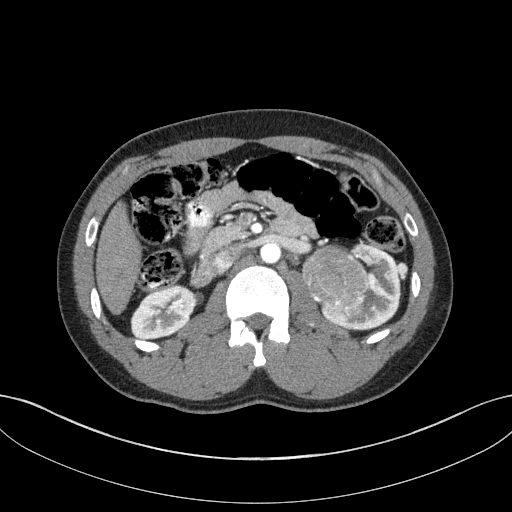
Picture 1: Arterial-phase CT, axial slice, soft-tissue window.
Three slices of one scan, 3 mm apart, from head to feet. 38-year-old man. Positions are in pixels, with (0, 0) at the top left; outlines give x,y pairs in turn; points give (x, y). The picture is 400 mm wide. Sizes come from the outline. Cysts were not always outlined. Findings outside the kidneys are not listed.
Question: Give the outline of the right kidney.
Answer: Outline (177,285,193,293,195,305,187,322,177,330,155,338,133,335,131,323,133,313,145,297), 57 mm in long axis.
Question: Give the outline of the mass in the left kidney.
Answer: Outline (328,245,344,248,363,267,366,287,358,314,346,315,313,298,303,278,302,267,306,257,317,249), 60 × 46 mm.
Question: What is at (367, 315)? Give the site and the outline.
Answer: Left kidney; outline (359,243,370,245,393,257,396,262,400,295,395,313,387,322,367,329,351,329,327,320,322,311,321,304,334,308,346,316,359,313,367,287,367,276,361,263,349,252).
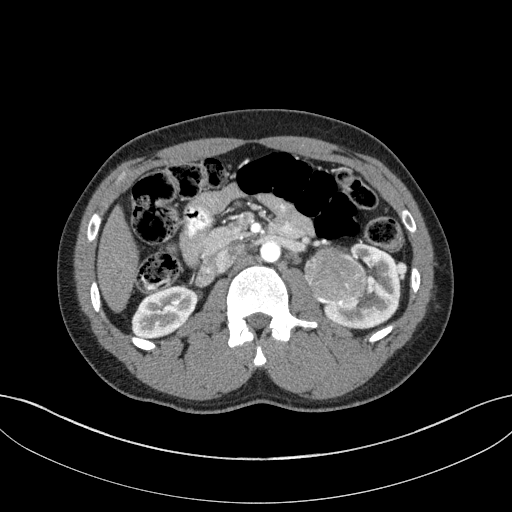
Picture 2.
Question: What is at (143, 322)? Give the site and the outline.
Answer: Right kidney, 58 × 34 mm; outline (173,286,184,287,196,294,197,300,193,311,172,332,155,337,144,337,133,332,133,315,140,302,148,295).
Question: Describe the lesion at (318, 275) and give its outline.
Answer: Mass in the left kidney, 51 mm in long axis; outline (326,247,339,248,347,252,362,267,365,276,364,289,349,305,343,306,320,300,314,295,305,278,304,268,306,260,318,250).
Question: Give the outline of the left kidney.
Answer: Outline (360,242,386,252,394,258,400,286,395,313,383,323,366,328,349,327,331,321,326,316,321,301,344,307,353,303,362,294,366,284,365,271,348,252,354,244).
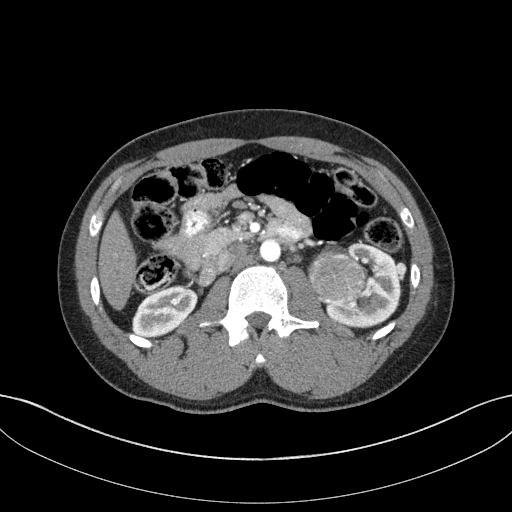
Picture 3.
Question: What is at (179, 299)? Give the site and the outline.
Answer: Right kidney, 57 mm in long axis; outline (174,286,181,286,196,294,196,301,192,310,169,331,156,336,146,336,133,330,133,317,138,306,148,296).
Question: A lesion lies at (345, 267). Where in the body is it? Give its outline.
Answer: Mass in the left kidney, 45 mm in long axis; outline (326,249,345,252,364,271,363,287,352,300,325,301,314,290,308,270,317,255).
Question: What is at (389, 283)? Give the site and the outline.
Answer: Left kidney; outline (355,243,370,245,391,255,396,264,400,287,394,313,381,323,361,327,331,319,326,312,324,301,352,301,363,289,364,271,345,252).
Tissue diagnosis of the mass in the left kidney: chromophobe RCC.